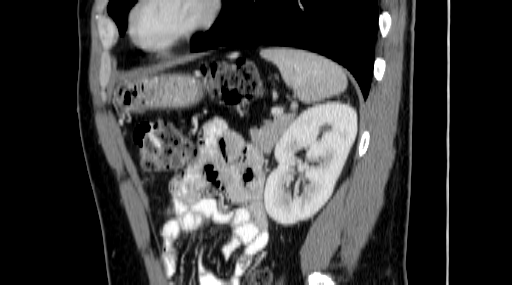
Sagittal reformat of a contrast-enhanced CT, soft-tissue window (W 360, L 60).
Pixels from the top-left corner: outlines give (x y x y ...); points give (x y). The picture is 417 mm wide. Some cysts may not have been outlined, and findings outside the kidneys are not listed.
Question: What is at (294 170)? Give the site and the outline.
Answer: Left kidney, 114 × 59 mm; outline (324 101 342 101 355 110 356 133 331 195 316 214 306 220 289 226 275 222 267 213 264 191 268 175 278 164 274 154 277 141 302 111).